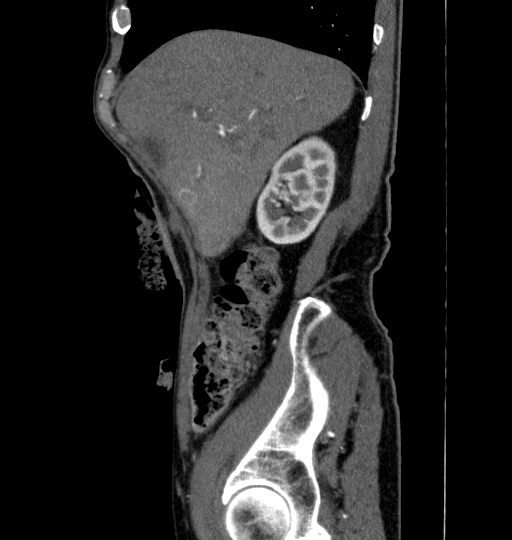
Sagittal reformat of a contrast-enhanced CT (arterial phase), soft-tissue window (W 450, L 110).
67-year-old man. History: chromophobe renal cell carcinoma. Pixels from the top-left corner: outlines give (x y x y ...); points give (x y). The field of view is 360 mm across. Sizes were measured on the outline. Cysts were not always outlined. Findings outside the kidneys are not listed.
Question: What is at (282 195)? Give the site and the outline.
Answer: Right kidney, 8.2 cm in long axis; outline (321 137 334 152 335 177 329 205 314 230 301 241 285 244 272 242 261 234 257 225 257 199 279 155 304 138).
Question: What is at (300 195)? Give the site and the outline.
Answer: Outer part of the region outlined for the tumor in the right kidney; outline (306 184 310 186 313 191 313 195 310 200 302 201 296 195 296 190 300 186).